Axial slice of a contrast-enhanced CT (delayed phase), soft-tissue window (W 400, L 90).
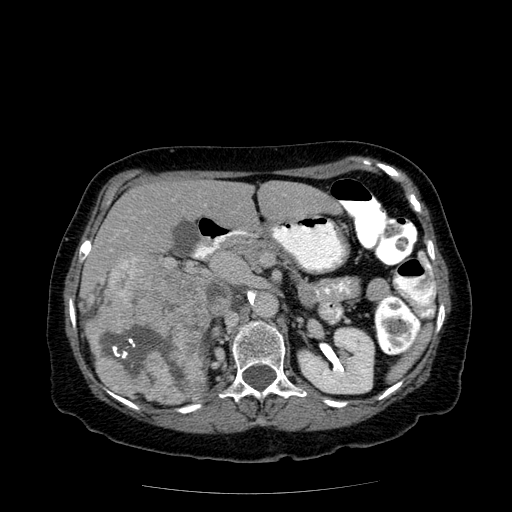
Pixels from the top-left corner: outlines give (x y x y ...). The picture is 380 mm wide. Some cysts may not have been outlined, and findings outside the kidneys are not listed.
[{"finding": "tumor in the right kidney", "details": "119 × 116 mm, about 105 HU", "outline": "(144 254 171 257 183 267 204 267 228 286 231 295 229 305 222 316 212 319 205 334 207 356 204 367 207 385 199 398 173 405 148 400 137 392 122 394 107 386 98 376 84 325 100 303 109 272 120 259)"}, {"finding": "left kidney", "details": "61 × 53 mm, about 215 HU", "outline": "(344 327 362 330 369 335 374 347 372 386 368 391 353 394 322 391 302 375 298 362 298 353 306 349 322 356 319 346 324 343 337 352 333 344 333 335 335 330)"}]
Tissue diagnosis of the tumor in the right kidney: renal cell carcinoma of the clear cell type.